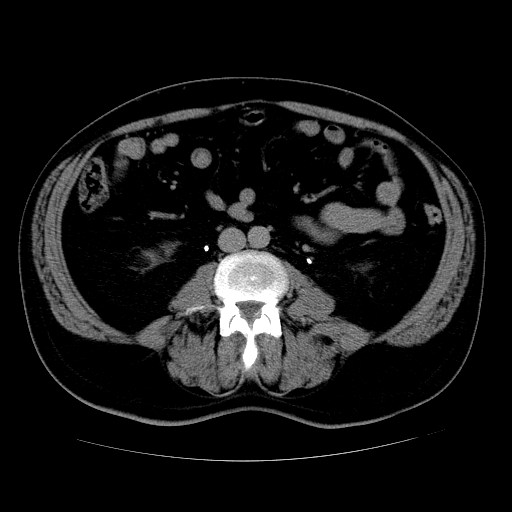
Delayed-phase CT, axial slice, soft-tissue window.
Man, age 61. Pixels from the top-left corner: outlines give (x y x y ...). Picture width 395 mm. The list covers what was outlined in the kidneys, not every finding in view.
The picture shows the right kidney (part 1 of 2), outline (150 250 154 251 162 260 152 265 143 256 143 252). The right kidney (part 2 of 2) is seen (1.3 cm in long axis); outline (166 243 174 243 175 245 172 253 168 256 165 256 161 245).